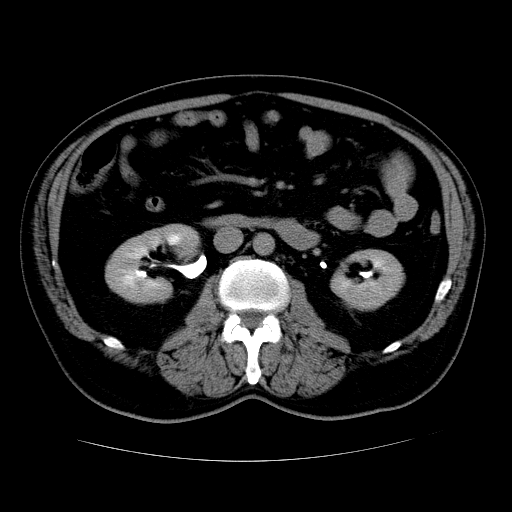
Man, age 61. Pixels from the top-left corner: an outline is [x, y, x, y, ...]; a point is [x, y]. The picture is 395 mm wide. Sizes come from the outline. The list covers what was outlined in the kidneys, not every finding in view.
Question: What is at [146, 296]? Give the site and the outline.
Answer: Right kidney; outline [168, 224, 186, 225, 197, 232, 199, 239, 195, 234, 185, 233, 173, 245, 177, 256, 189, 259, 199, 246, 185, 267, 184, 275, 160, 265, 153, 268, 141, 267, 150, 276, 172, 279, 172, 296, 164, 302, 134, 303, 109, 288, 104, 277, 106, 262, 126, 239].
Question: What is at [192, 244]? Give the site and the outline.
Answer: Region outlined for the tumor in the lower pole of the right kidney; outline [186, 234, 195, 234, 199, 240, 199, 244, 193, 256, 189, 258, 177, 256, 174, 252, 174, 246, 180, 236].
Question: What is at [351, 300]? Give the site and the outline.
Answer: Left kidney, 5.9 × 4.8 cm, averaging 100 HU; outline [378, 249, 388, 252, 401, 263, 405, 277, 396, 296, 374, 310, 349, 309, 332, 292, 332, 274, 339, 262, 354, 252].
Pathology of the tumor in the lower pole of the right kidney: papillary RCC.
Delayed-phase CT, axial slice, soft-tissue window (W 300, L 70).